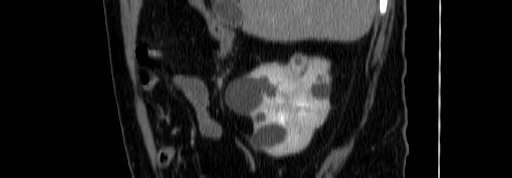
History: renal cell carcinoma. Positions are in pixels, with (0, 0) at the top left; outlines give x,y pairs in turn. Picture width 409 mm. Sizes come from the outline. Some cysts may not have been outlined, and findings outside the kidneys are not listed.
A cyst in the middle part of the right kidney (no. 1) is seen (42 × 31 mm, averaging 15 HU); outline (245,75,267,78,271,86,276,88,276,95,270,99,264,94,262,103,249,114,241,115,227,105,225,91,235,78). Right renal cyst: 30 mm in long axis, mean 10 HU; outline (263,125,281,125,285,129,284,140,283,142,281,143,275,143,272,146,266,146,262,149,256,149,254,148,250,141,254,131). The picture shows the right kidney, 90 × 72 mm, averaging 165 HU; outline (294,54,293,61,297,66,303,61,300,54,329,60,330,86,327,83,314,83,311,87,310,92,316,100,329,97,330,111,308,145,300,152,289,155,270,155,265,152,266,147,283,142,286,130,281,124,264,124,254,130,250,113,262,103,264,94,271,100,276,95,277,89,271,86,268,78,251,77,249,73,263,62,288,62). Cyst in the middle part of the right kidney (no. 2): 16 × 13 mm, averaging 15 HU; outline (327,84,330,87,330,93,325,99,316,99,311,93,312,85).
Sagittal reformat of a contrast-enhanced CT, soft-tissue window (W 450, L 110).